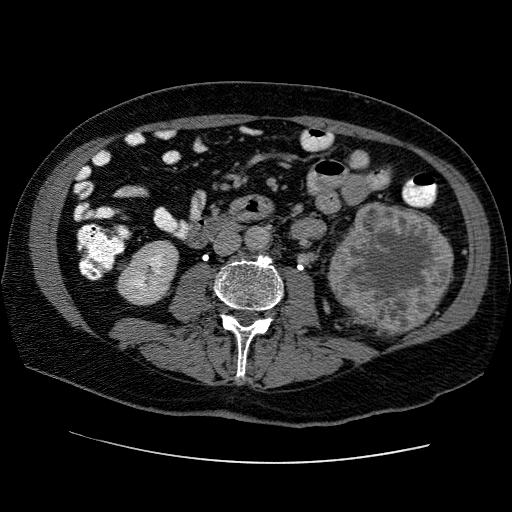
Picture 1: Axial slice of a delayed-phase CT, soft-tissue window.
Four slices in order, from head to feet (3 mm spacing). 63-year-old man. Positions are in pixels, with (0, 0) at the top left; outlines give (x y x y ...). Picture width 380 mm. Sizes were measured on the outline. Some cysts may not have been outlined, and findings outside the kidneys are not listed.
FINDINGS:
1. The picture shows the right kidney, 54 × 36 mm; outline (157 240 166 240 175 248 178 258 165 295 148 304 127 301 117 289 120 273 142 246).
2. A left renal mass is seen (100 × 95 mm); outline (373 202 411 209 428 215 447 237 453 255 452 279 434 311 420 325 399 333 388 334 358 322 351 311 335 297 327 277 331 257 353 224 358 210).
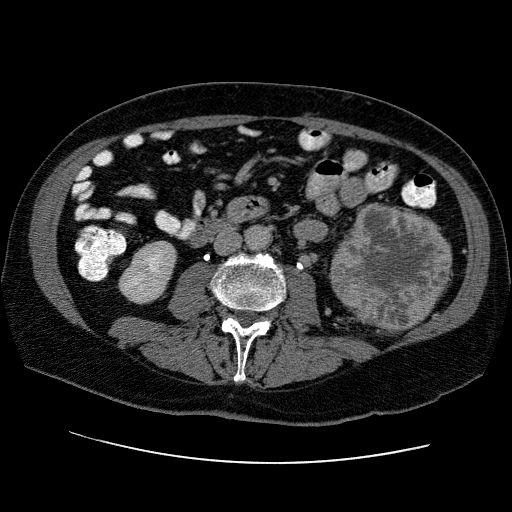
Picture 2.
FINDINGS:
1. The picture shows the right kidney, 52 × 33 mm; outline (160 240 169 243 175 250 176 258 163 293 148 302 138 303 127 299 120 292 118 283 134 253).
2. A left renal mass is seen (98 × 94 mm); outline (371 203 408 209 428 217 438 225 451 249 450 280 434 308 422 321 401 331 389 332 358 320 336 296 328 276 334 251 353 226 360 209).
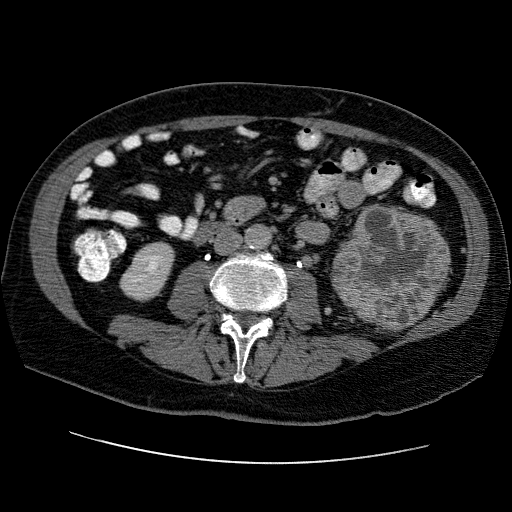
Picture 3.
FINDINGS:
1. Right kidney: 49 mm in long axis; outline (161 242 170 245 174 258 159 293 144 300 125 295 120 287 120 279 135 253 153 243).
2. The picture shows a left renal mass, 96 × 91 mm; outline (375 204 424 215 434 221 446 240 450 254 447 278 433 305 413 324 395 331 364 321 344 305 335 292 330 277 332 262 340 244 348 238 364 208).
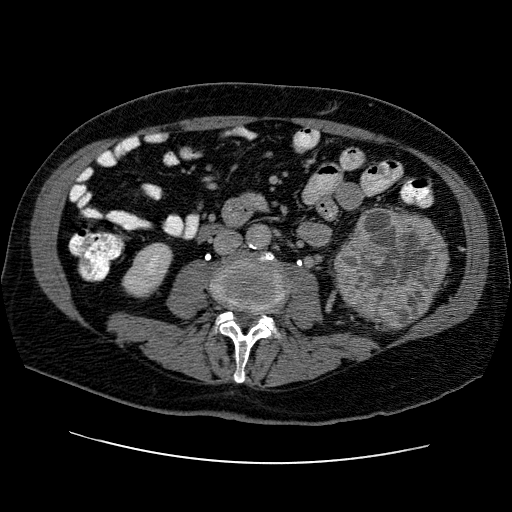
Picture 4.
FINDINGS:
1. The picture shows the right kidney, 46 mm in long axis; outline (156 243 166 245 170 249 172 257 161 283 146 296 136 296 127 293 122 285 122 281 136 255 143 248).
2. The picture shows a left renal mass, 93 × 87 mm; outline (375 207 423 215 433 222 447 246 447 270 433 301 421 316 397 329 388 329 380 322 359 315 345 304 334 282 333 262 336 254 352 233 361 213).
IMPRESSION: The left renal mass proved to be renal cell carcinoma of the clear cell type.